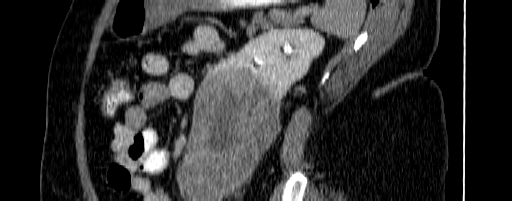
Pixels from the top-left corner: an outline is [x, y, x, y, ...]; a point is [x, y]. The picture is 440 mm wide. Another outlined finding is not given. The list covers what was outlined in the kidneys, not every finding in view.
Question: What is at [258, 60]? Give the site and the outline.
Answer: Left kidney; outline [304, 26, 316, 29, 325, 41, 322, 52, 314, 59, 303, 77, 292, 84, 280, 101, 269, 85, 256, 73, 243, 66, 223, 66, 219, 62, 237, 51, 251, 38, 269, 29, 295, 29].
Sagittal reformat of a delayed-phase CT, soft-tissue window (W 400, L 90).